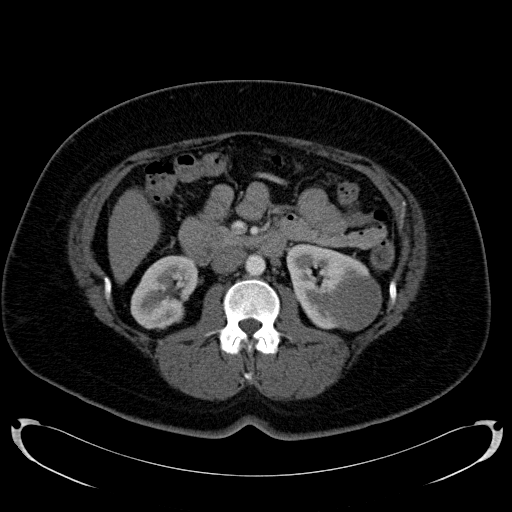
Picture 1: Contrast-enhanced CT, axial slice, soft-tissue window.
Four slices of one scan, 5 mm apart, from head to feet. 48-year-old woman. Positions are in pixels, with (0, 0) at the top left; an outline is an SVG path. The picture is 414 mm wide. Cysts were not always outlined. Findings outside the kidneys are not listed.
The picture shows the right kidney, 6.7 × 4.6 cm; outline M170 255L190 259L198 271V283L183 303V319L164 328H148L139 325L131 313V298L148 267Z. The picture shows the left kidney, outline M307 244L336 250L358 260L367 268L370 275L354 273L344 275L326 293L324 303L326 313L339 327L323 328L316 326L302 309L294 292L287 265L288 250L294 246Z. A left renal mass is seen (4.9 × 4.4 cm); outline M353 274L372 276L379 287L381 301L378 312L371 323L358 330L341 328L333 322L327 313L325 303L327 292L344 276Z.
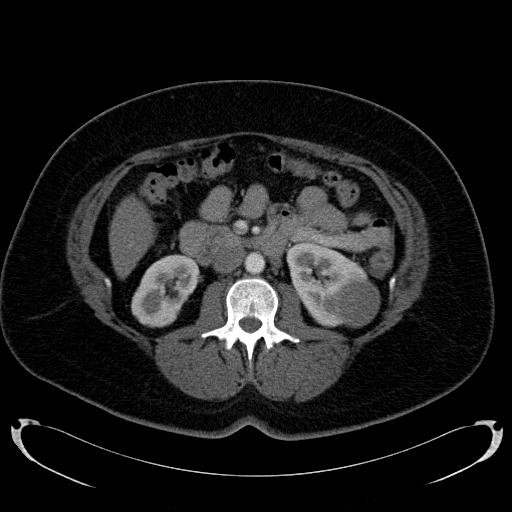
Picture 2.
The picture shows the right kidney, 6.7 × 4.1 cm; outline M172 254L193 259L198 265V282L175 320L164 326H147L138 322L132 313L131 302L148 266Z. The picture shows the left kidney, outline M312 243L336 250L364 268L367 279H352L329 297L332 312L343 324L323 326L314 321L304 307L289 272L287 253L292 246Z. Left renal mass: 4.2 × 3.7 cm; outline M352 280H368L377 287L379 302L377 313L370 322L362 326L345 325L332 313L330 307V296L342 285Z.
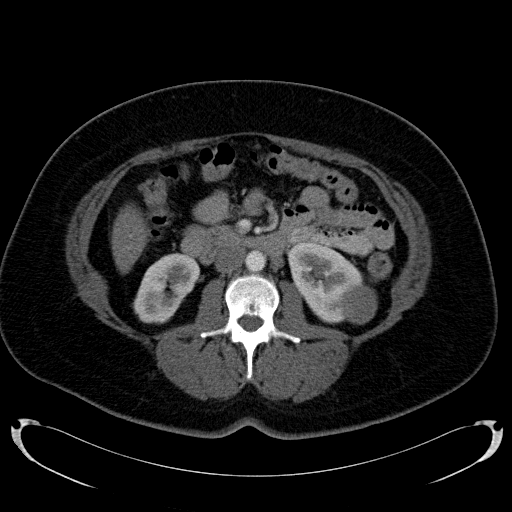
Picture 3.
The right kidney is seen (6.6 × 4.0 cm); outline M173 253L192 258L198 264V278L170 319L158 324L139 320L133 302L148 266Z. Left kidney: 7.3 × 5.1 cm; outline M311 242L336 250L361 272L364 283L346 288L336 301L343 321L332 324L322 321L303 300L292 279L288 264V251L293 246Z. The picture shows the edge of the left renal mass, 3.4 × 3.1 cm; outline M363 284L375 290L377 297V308L375 314L368 321L363 324H356L344 319L340 312L337 302L340 294L347 288L353 285Z.
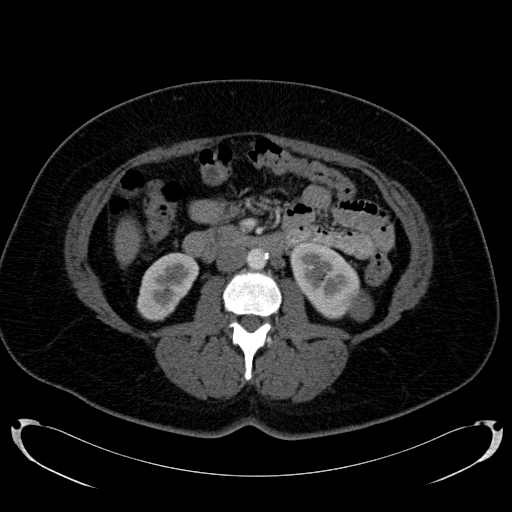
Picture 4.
The right kidney is seen (6.3 cm in long axis); outline M172 252L183 253L194 259L198 264V275L172 313L160 320L142 317L137 310L136 301L142 277L148 266Z. The picture shows the left kidney, 6.9 × 4.5 cm; outline M310 242L335 250L355 270L360 287L349 295L346 313L341 317L330 319L319 313L295 280L290 256L291 250L301 243Z. The edge of the left renal mass is seen (2.7 cm in long axis); outline M361 288L364 289L368 294L373 305L372 314L369 318L362 321L353 319L347 312V302L349 296Z.
Pathology of the left renal mass: papillary RCC.